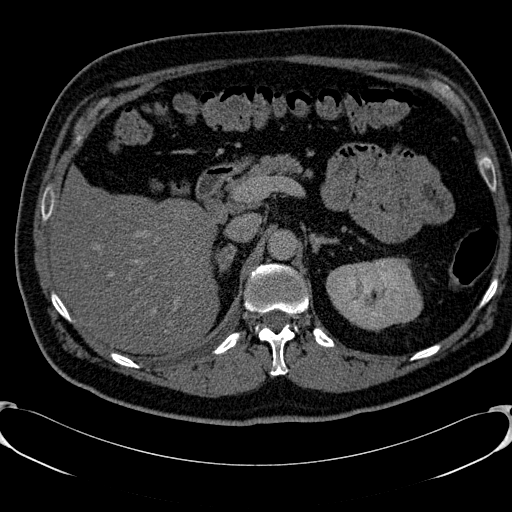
Picture 1: Axial slice of a venous-phase CT, soft-tissue window (W 450, L 110).
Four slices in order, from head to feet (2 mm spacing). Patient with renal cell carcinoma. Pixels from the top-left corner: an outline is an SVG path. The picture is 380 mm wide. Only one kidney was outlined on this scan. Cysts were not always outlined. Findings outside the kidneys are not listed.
The picture shows the left kidney, 75 × 57 mm, averaging 115 HU; outline M383 258L408 259L422 300V307L414 319L378 330L368 329L352 323L332 305L325 286L330 271L344 265Z.
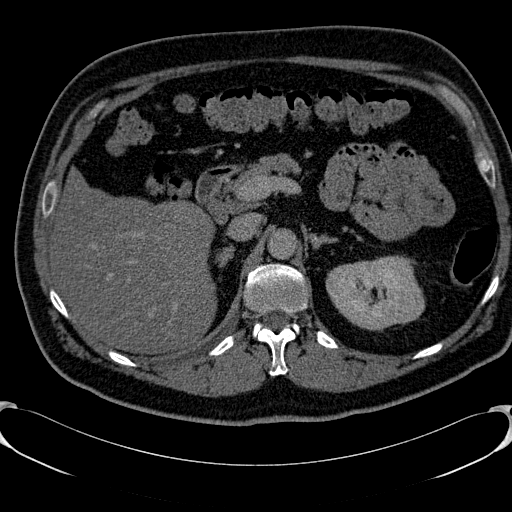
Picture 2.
The picture shows the left kidney, 77 × 58 mm, mean 115 HU; outline M395 255L412 259L415 279L424 297V307L418 318L408 322L395 323L379 330L363 328L353 324L334 307L326 290L325 280L328 271L340 265Z.
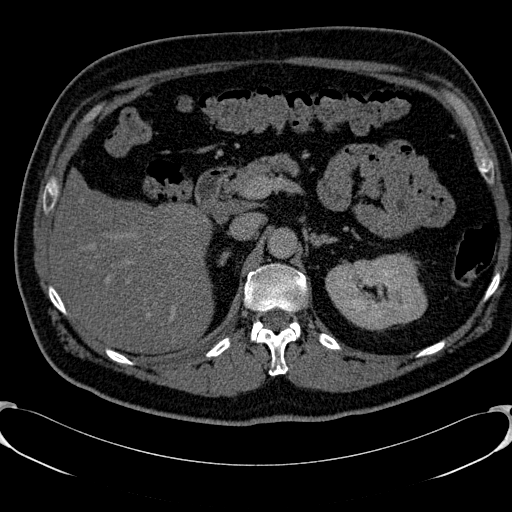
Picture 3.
The left kidney is seen (78 mm in long axis, averaging 110 HU); outline M397 253H405L411 257L416 263V277L423 289L426 305L419 317L403 324H393L380 330L356 325L335 307L325 288L327 273L345 262L372 260Z.
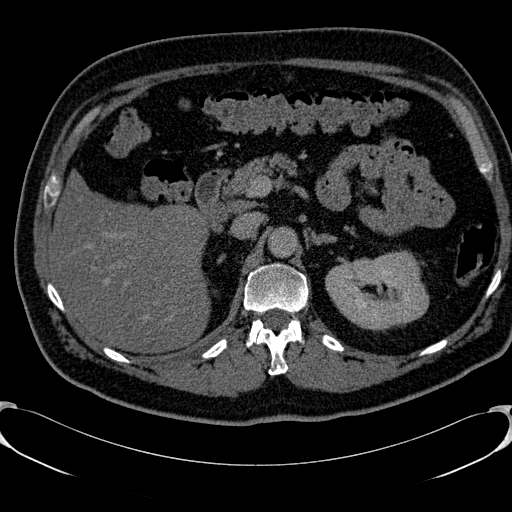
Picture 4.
The left kidney is seen (80 × 61 mm, averaging 110 HU); outline M401 250L412 253L418 262L428 303L425 312L411 321L380 330L361 327L335 307L325 289L324 280L328 270L345 261L373 259Z.